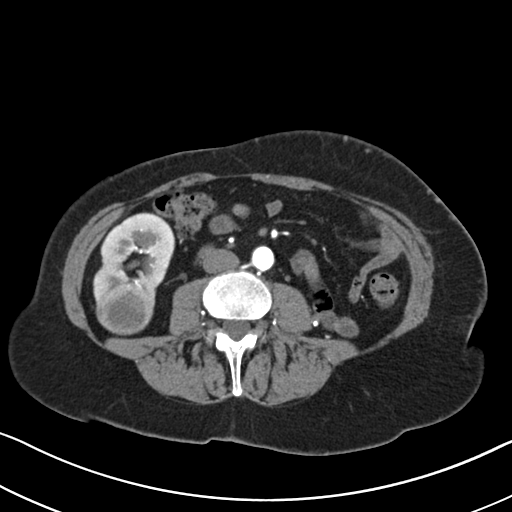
Picture 1: Axial slice of an arterial-phase CT, soft-tissue window.
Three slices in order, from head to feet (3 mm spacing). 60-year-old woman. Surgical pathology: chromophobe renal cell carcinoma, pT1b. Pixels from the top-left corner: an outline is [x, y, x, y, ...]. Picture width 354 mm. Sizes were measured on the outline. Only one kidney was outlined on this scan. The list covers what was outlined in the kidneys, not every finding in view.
FINDINGS:
1. Tumor in the right kidney: 42 × 35 mm; outline [124, 283, 140, 285, 152, 295, 154, 304, 148, 323, 141, 330, 129, 334, 118, 334, 106, 329, 96, 317, 96, 302, 101, 295].
2. The picture shows the right kidney, 75 × 51 mm; outline [140, 213, 154, 214, 167, 222, 173, 231, 175, 244, 164, 278, 156, 287, 154, 302, 152, 295, 140, 285, 124, 282, 112, 288, 95, 302, 93, 279, 102, 265, 101, 246, 107, 232, 121, 221].
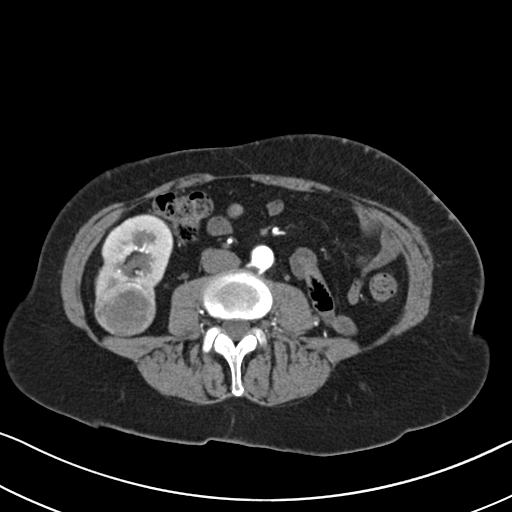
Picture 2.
FINDINGS:
1. A tumor in the right kidney is seen (44 × 38 mm); outline [119, 282, 137, 283, 153, 294, 154, 317, 148, 327, 139, 333, 124, 336, 113, 334, 103, 329, 95, 318, 96, 296].
2. The picture shows the right kidney, 72 × 49 mm; outline [148, 214, 163, 219, 173, 236, 173, 247, 163, 277, 155, 286, 154, 295, 137, 283, 120, 281, 95, 297, 95, 280, 103, 265, 102, 247, 108, 233, 121, 222, 138, 215].
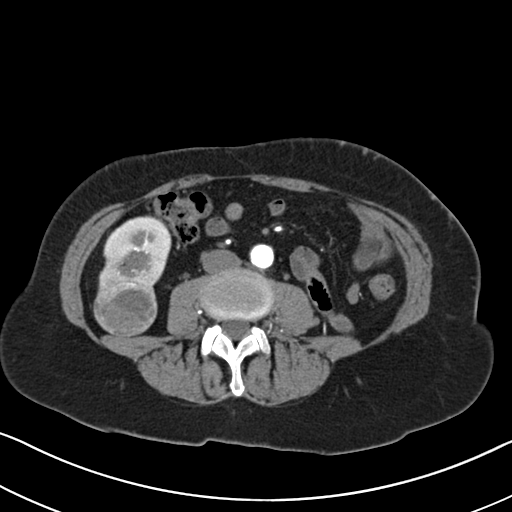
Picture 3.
FINDINGS:
1. A tumor in the right kidney is seen (45 × 40 mm); outline [124, 280, 150, 287, 155, 297, 156, 314, 149, 328, 135, 335, 120, 336, 101, 328, 95, 319, 93, 306, 96, 295, 104, 285].
2. Right kidney: 67 mm in long axis; outline [149, 216, 162, 220, 170, 235, 170, 248, 164, 269, 153, 285, 153, 291, 137, 281, 121, 279, 105, 285, 98, 292, 99, 275, 105, 263, 103, 249, 108, 235, 120, 224, 132, 218].